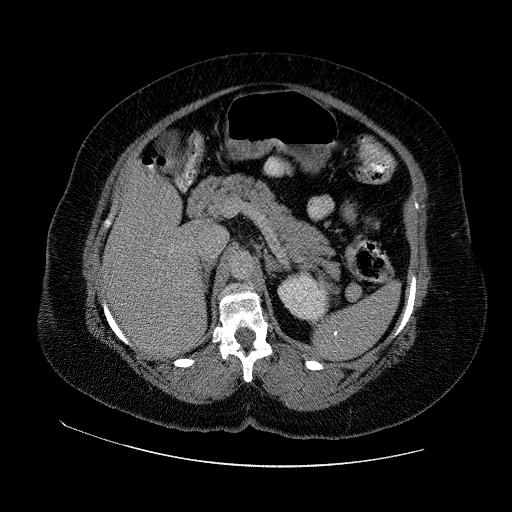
TECHNIQUE: Delayed-phase CT, axial slice, soft-tissue window (W 400, L 90).
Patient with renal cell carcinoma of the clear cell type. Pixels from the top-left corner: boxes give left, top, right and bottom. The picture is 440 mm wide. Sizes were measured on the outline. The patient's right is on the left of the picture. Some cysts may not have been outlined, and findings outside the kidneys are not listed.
FINDINGS: The picture shows the left kidney, 48 mm in long axis; <box>278 273 330 321</box>.